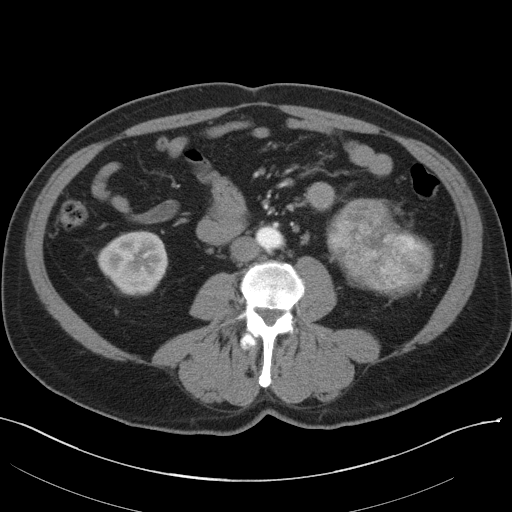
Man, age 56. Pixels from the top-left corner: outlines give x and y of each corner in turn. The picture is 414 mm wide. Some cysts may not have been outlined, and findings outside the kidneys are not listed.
FINDINGS:
1. Right kidney: 58 × 53 mm, averaging 90 HU; <outline>135 231 147 231 158 235 167 256 167 266 159 283 152 291 143 295 121 293 102 273 97 261 99 250 110 240</outline>.
2. Left renal mass: 92 mm in long axis, about 65 HU; <outline>352 199 387 200 394 222 424 238 430 245 432 263 427 279 414 290 395 297 350 284 328 249 327 225 333 215</outline>.
IMPRESSION: The left renal mass proved to be clear cell renal cell carcinoma.
Contrast-enhanced CT, axial slice, soft-tissue window (W 400, L 40).